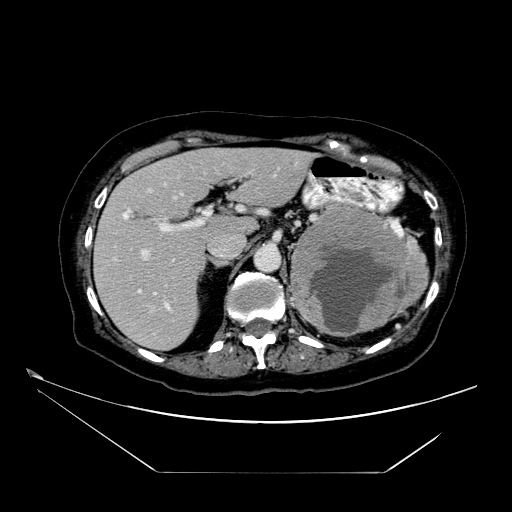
Axial slice of a contrast-enhanced CT, soft-tissue window (W 300, L 70).
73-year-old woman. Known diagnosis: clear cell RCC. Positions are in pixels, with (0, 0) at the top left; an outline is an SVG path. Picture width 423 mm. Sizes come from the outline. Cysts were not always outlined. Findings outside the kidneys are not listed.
- Region outlined for the tumor in the left kidney: outline M331 203L358 207L379 216L388 233L391 251L404 265L405 281L410 293L408 302L392 313L383 325L347 337L320 332L301 319L291 302L292 253L301 234Z